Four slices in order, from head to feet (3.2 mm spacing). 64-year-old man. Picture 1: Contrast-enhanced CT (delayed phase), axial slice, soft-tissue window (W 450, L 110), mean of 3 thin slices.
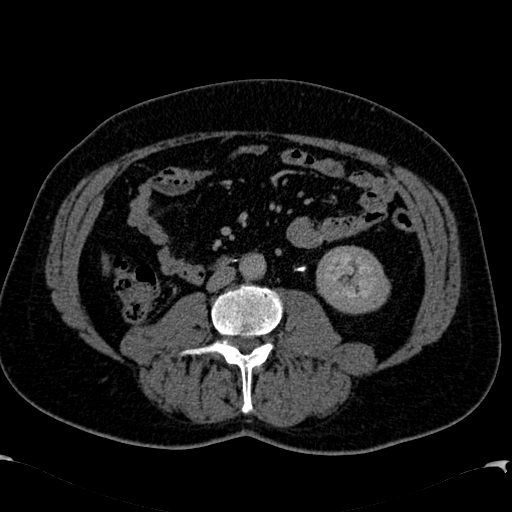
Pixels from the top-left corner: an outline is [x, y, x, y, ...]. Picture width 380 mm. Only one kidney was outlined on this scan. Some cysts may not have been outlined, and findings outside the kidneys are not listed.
FINDINGS: The left kidney is seen (58 mm in long axis, mean 105 HU); outline [341, 246, 356, 246, 371, 252, 381, 265, 390, 284, 385, 302, 374, 310, 355, 314, 341, 311, 328, 304, 317, 292, 317, 265, 324, 253].
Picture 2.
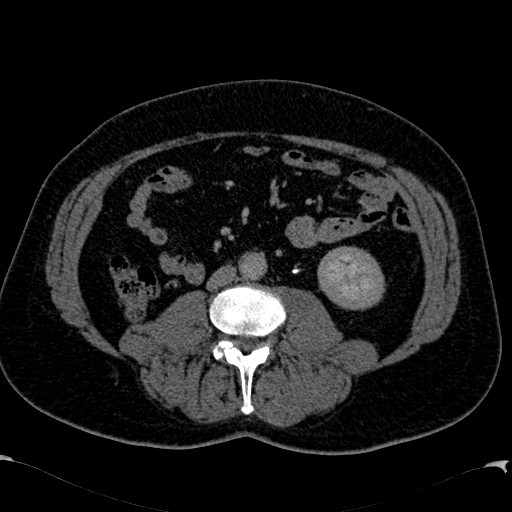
FINDINGS: Left kidney: 54 mm in long axis, averaging 110 HU; outline [342, 246, 352, 246, 373, 256, 384, 278, 385, 289, 382, 299, 371, 307, 355, 310, 331, 302, 319, 289, 317, 278, 319, 262, 328, 251].
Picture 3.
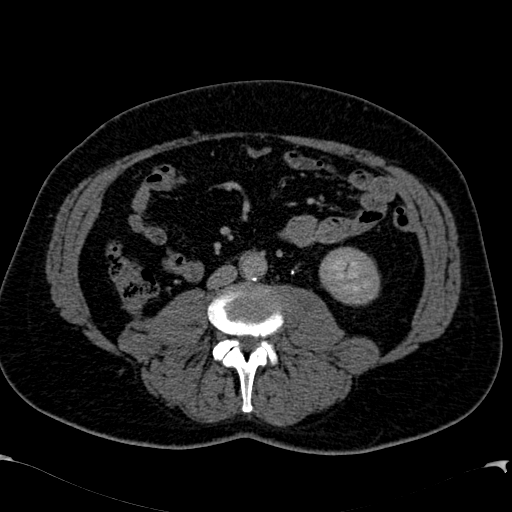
FINDINGS: Left kidney: 50 × 41 mm, averaging 110 HU; outline [352, 247, 370, 256, 380, 275, 377, 298, 357, 306, 332, 298, 322, 287, 318, 274, 321, 261, 330, 251].
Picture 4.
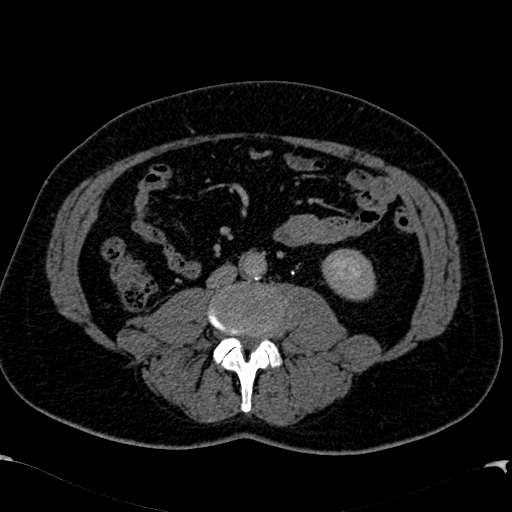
FINDINGS: Left kidney: 45 mm in long axis, averaging 110 HU; outline [340, 249, 359, 251, 372, 266, 375, 288, 372, 295, 354, 300, 335, 293, 322, 273, 321, 265, 325, 257].